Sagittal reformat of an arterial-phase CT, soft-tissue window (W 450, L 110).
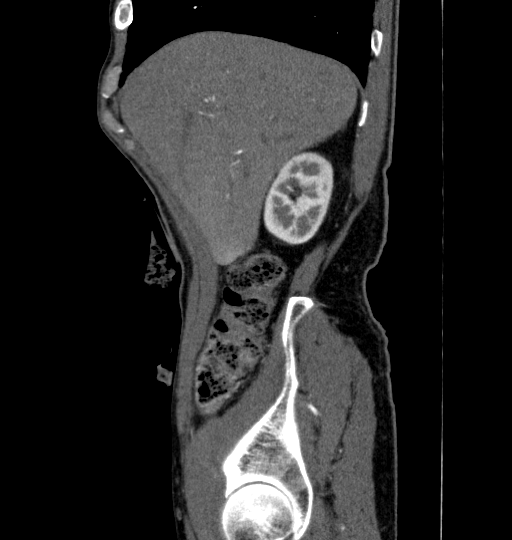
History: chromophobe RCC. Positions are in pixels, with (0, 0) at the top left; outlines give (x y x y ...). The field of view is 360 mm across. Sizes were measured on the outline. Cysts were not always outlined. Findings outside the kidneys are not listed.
Right kidney: 68 × 44 mm; outline (314 151 324 155 333 168 333 187 329 205 314 236 305 242 289 244 276 239 264 226 262 217 264 199 279 168 295 154).